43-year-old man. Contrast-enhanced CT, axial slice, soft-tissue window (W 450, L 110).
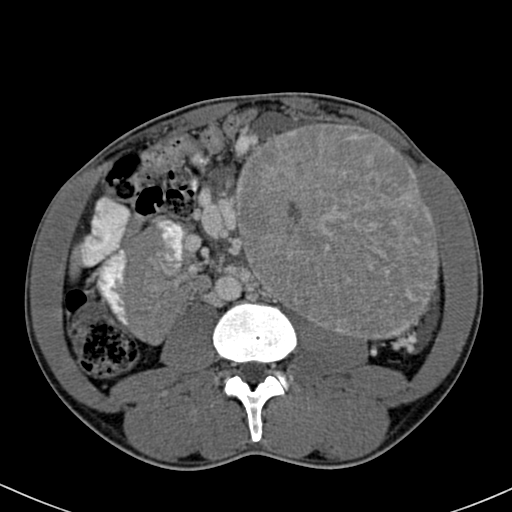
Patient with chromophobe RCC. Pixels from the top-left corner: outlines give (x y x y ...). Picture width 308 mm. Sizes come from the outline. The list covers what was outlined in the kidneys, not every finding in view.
- Region outlined for the tumor in the left kidney: outline (312 123 349 125 375 133 403 154 412 169 421 197 432 216 439 263 435 291 427 311 417 324 393 337 351 337 317 326 269 296 255 278 245 257 244 242 238 230 238 180 244 163 254 148 268 138)